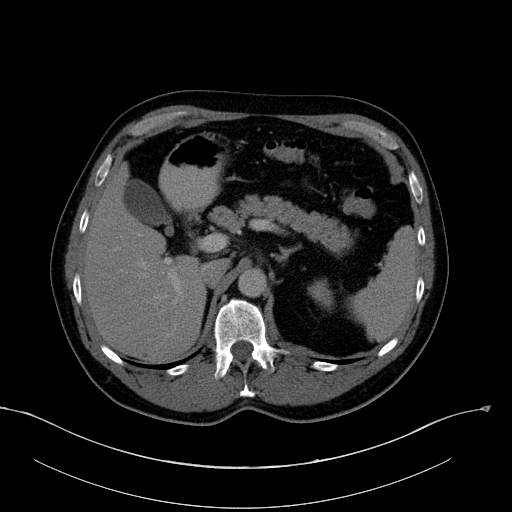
Picture 1: Axial slice of a venous-phase CT, soft-tissue window (W 450, L 110).
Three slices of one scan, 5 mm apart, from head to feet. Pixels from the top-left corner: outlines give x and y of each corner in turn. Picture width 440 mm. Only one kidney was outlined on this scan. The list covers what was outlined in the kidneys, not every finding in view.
- Left kidney: 3.0 × 1.9 cm, averaging 45 HU; <outline>323 278 326 280 328 288 332 292 334 302 330 310 327 310 318 305 308 293 307 287 311 284 314 280</outline>
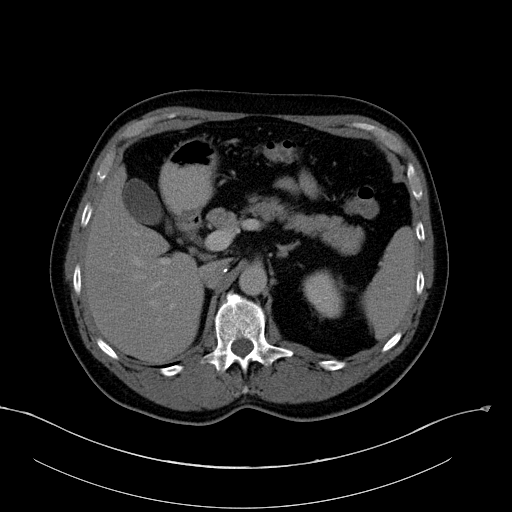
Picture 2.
- Left kidney: 4.5 × 3.1 cm, mean 100 HU; <outline>322 270 329 271 337 281 343 300 343 308 338 317 330 318 321 315 306 298 303 291 303 281 313 272</outline>
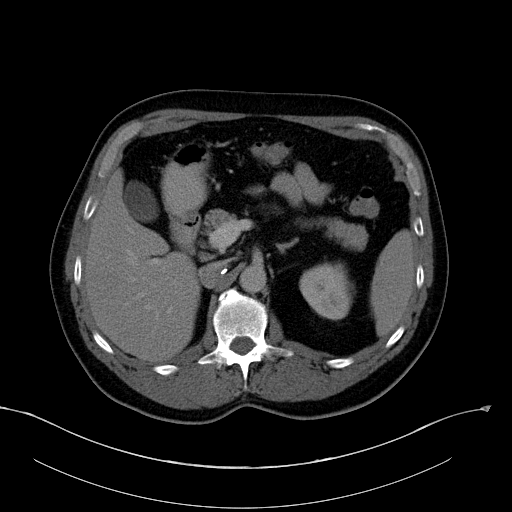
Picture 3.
- Left kidney: 5.3 × 4.5 cm, mean 105 HU; <outline>318 264 344 264 352 286 352 302 345 317 326 318 308 305 299 288 299 279 304 271</outline>